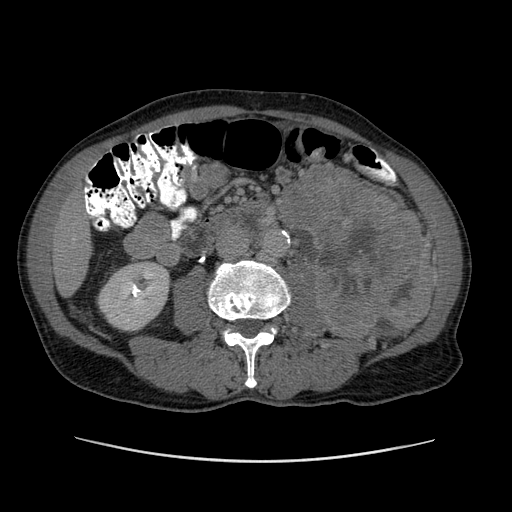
Picture 1: Axial slice of a delayed-phase CT, soft-tissue window (W 450, L 110).
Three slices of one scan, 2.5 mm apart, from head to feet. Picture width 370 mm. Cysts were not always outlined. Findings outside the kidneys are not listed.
- Right kidney: 5.7 × 4.5 cm, about 155 HU
- Mass in the left kidney: 14.0 cm in long axis, averaging 70 HU
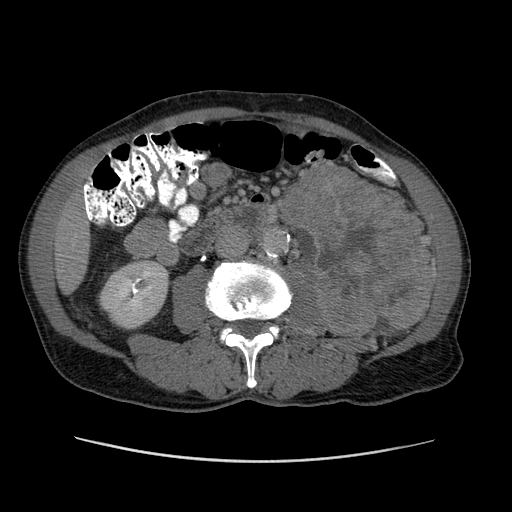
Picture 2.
- Right kidney: 5.5 × 4.4 cm, about 155 HU
- Mass in the left kidney: 13.9 cm in long axis, about 75 HU
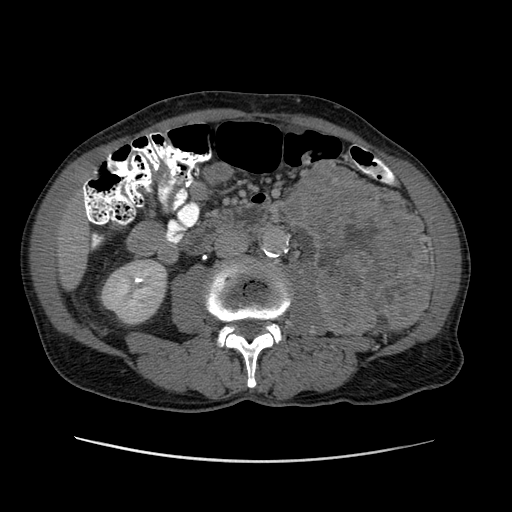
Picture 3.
- Right kidney: 5.2 × 4.3 cm, averaging 155 HU
- Mass in the left kidney: 13.8 cm in long axis, mean 70 HU
Tissue diagnosis of the mass in the left kidney: clear cell RCC.